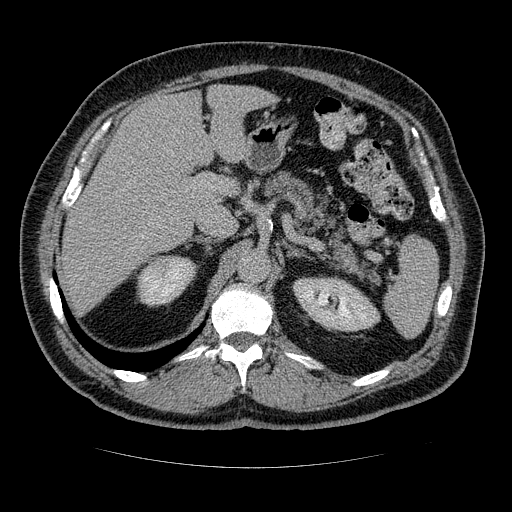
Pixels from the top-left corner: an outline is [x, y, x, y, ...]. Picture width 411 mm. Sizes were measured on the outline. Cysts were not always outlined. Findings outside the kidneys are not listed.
Right renal mass: 2.1 × 2.0 cm, about 90 HU; outline [163, 255, 171, 258, 171, 268, 168, 277, 162, 279, 150, 275, 147, 267, 153, 257]. The right kidney is seen (about 110 HU); outline [168, 255, 187, 257, 196, 264, 196, 273, 191, 283, 171, 303, 150, 306, 137, 301, 137, 277, 147, 265, 150, 275, 162, 280, 168, 277, 172, 269, 172, 259]. The picture shows the left kidney, 7.6 × 4.3 cm, mean 105 HU; outline [303, 277, 345, 279, 370, 298, 379, 313, 379, 320, 367, 329, 348, 332, 329, 330, 306, 315, 292, 291, 292, 284, 296, 278].
Tissue diagnosis of the right renal mass: renal cell carcinoma of the clear cell type.
Contrast-enhanced CT (delayed phase), axial slice, soft-tissue window (W 350, L 50).